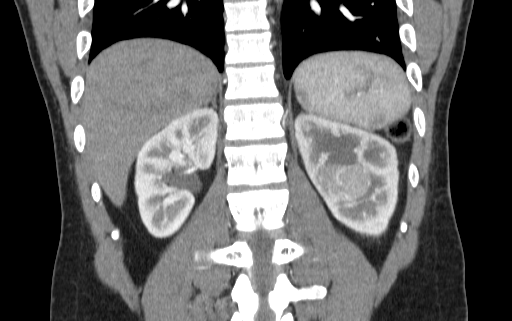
Coronal reformat of a contrast-enhanced CT (arterial phase), soft-tissue window (W 400, L 40).
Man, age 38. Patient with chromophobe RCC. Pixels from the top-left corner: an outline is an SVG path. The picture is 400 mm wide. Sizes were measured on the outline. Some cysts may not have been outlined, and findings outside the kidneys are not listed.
The right kidney is seen (11.0 × 5.3 cm); outline M201 107H209L215 111L218 120L213 159L209 168L199 170L183 180L194 201L180 228L167 237H155L142 223L134 186L138 152L144 142L173 119Z. The picture shows a left renal mass, 4.0 × 2.7 cm, mean 105 HU; outline M330 164L360 166L368 177L366 192L352 199H340L322 191L318 183L323 166Z. The picture shows the left kidney, outline M301 113L315 115L366 130L386 138L394 146L398 172L397 199L393 214L384 233L375 237L358 233L340 222L331 213L304 167L295 134V120L298 115Z.